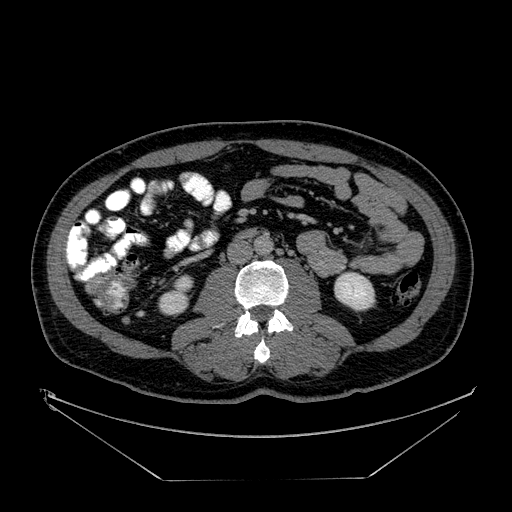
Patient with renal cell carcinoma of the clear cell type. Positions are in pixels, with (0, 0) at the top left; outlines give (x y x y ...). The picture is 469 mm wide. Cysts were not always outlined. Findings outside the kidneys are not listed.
[{"finding": "right kidney", "details": "44 × 26 mm, averaging 140 HU", "outline": "(184 274 190 275 192 278 193 282 191 288 187 292 188 303 187 308 182 313 176 315 166 315 161 313 157 303 160 296 172 288 173 283 177 278)"}, {"finding": "left kidney", "details": "44 × 33 mm, about 175 HU", "outline": "(351 271 368 278 372 283 375 294 375 306 366 310 356 311 341 304 335 298 333 291 336 277 345 272)"}]
Contrast-enhanced CT, axial slice, soft-tissue window (W 400, L 90).